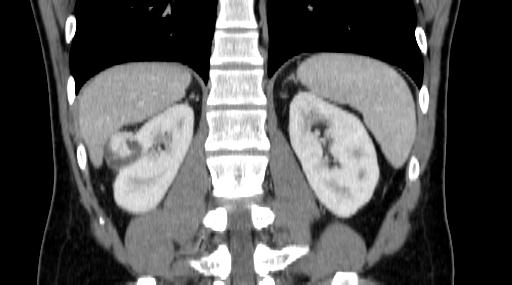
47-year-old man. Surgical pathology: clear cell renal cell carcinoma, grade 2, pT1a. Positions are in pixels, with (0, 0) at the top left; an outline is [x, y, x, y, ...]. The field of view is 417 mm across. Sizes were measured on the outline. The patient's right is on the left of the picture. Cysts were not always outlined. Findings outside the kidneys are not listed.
Region outlined for the tumor in the right kidney: outline [116, 132, 133, 132, 144, 148, 142, 155, 132, 164, 115, 171, 107, 164, 103, 144]. The right kidney is seen; outline [174, 104, 189, 105, 193, 111, 192, 137, 163, 198, 156, 207, 138, 214, 119, 207, 113, 194, 117, 172, 137, 161, 145, 149, 135, 132, 147, 120]. Left kidney: 110 × 61 mm; outline [298, 92, 312, 92, 354, 114, 372, 141, 378, 165, 378, 180, 366, 204, 349, 217, 338, 217, 322, 204, 311, 188, 293, 149, 288, 130, 289, 105].
Coronal reformat of a contrast-enhanced CT, soft-tissue window (W 360, L 60).